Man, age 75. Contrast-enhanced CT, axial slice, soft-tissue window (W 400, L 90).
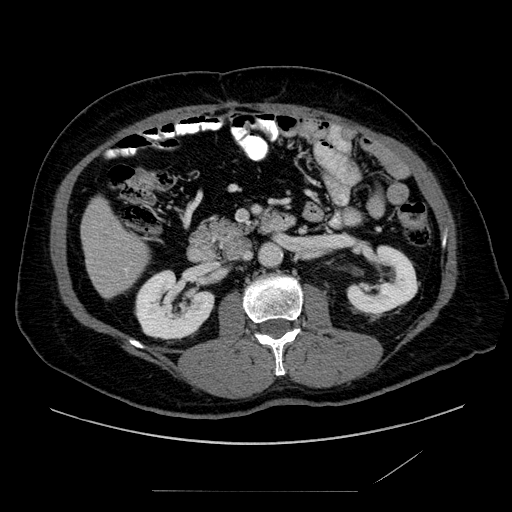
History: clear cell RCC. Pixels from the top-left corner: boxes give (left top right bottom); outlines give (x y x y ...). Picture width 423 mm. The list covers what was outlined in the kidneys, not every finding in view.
- Right kidney: 67 × 58 mm; outline (160 271 172 271 177 280 182 275 191 281 187 283 184 291 196 283 199 285 200 290 210 291 214 297 209 316 199 329 179 339 162 339 144 334 135 314 137 292 145 281)
- Left kidney (part 1 of 2): 8 × 5 mm; box (354 270 363 275)
- Left kidney (part 2 of 2): 61 mm in long axis; outline (380 245 398 250 408 257 415 271 418 287 414 296 404 304 380 313 364 312 354 308 347 297 346 288 354 283 373 284 380 278 370 261)